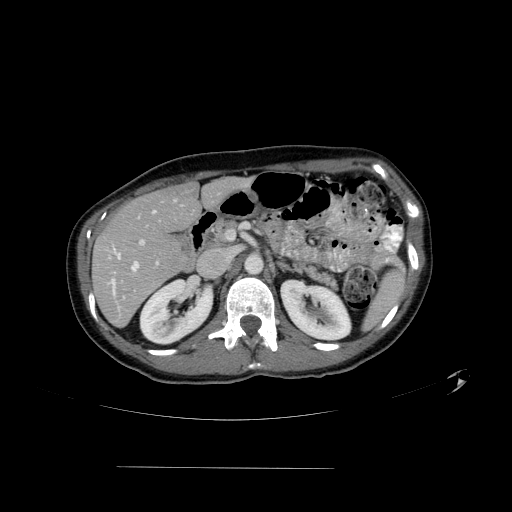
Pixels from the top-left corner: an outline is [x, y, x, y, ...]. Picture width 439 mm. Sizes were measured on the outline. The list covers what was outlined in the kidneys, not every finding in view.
Region outlined for the tumor in the right kidney: outline [164, 321, 167, 322, 171, 327, 170, 334, 164, 338, 154, 338, 152, 333, 154, 325]. Right kidney: 72 mm in long axis; outline [180, 278, 199, 288, 211, 287, 212, 308, 196, 329, 169, 344, 158, 344, 144, 338, 139, 324, 140, 313, 147, 299, 165, 284]. The left kidney is seen (72 mm in long axis); outline [289, 279, 302, 280, 309, 285, 324, 286, 335, 293, 344, 304, 350, 318, 351, 328, 349, 333, 342, 338, 322, 339, 302, 331, 293, 324, 283, 306, 280, 293, 282, 283].
Venous-phase CT, axial slice, soft-tissue window (W 400, L 90).